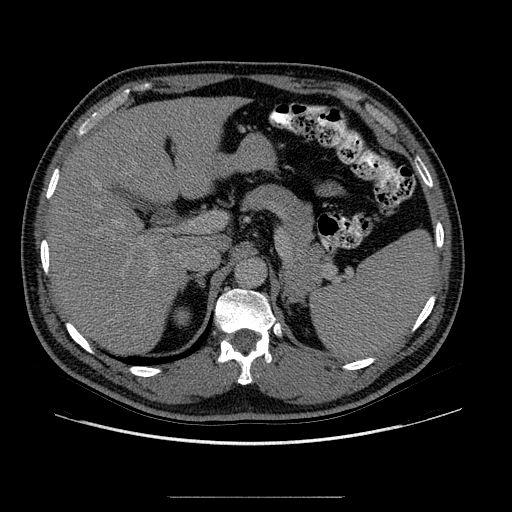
Axial slice of a delayed-phase CT, soft-tissue window (W 450, L 110), mean of 5 thin slices.
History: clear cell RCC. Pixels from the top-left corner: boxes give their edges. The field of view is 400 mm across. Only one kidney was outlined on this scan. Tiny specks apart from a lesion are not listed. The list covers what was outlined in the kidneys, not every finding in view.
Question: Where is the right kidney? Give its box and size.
Answer: Box (left=179, top=313, right=185, bottom=319), 6 mm in long axis.